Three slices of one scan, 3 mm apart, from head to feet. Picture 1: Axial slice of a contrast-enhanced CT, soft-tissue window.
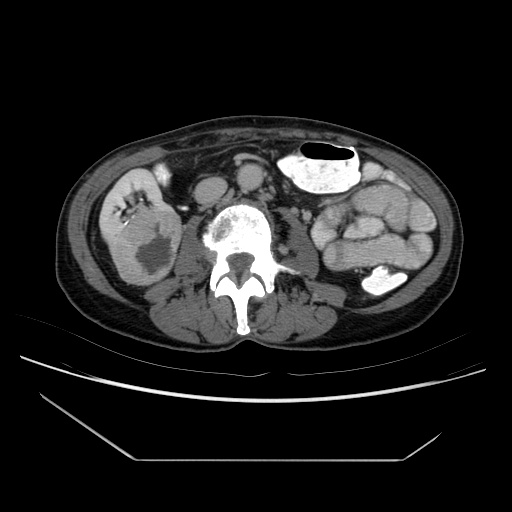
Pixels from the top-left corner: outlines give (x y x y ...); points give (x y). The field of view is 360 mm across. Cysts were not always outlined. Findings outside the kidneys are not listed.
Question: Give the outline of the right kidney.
Answer: Outline (133 168 146 168 158 183 165 202 173 209 147 206 135 210 115 234 110 253 101 237 98 223 103 198 123 174).
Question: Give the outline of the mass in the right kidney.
Answer: Outline (146 207 172 209 179 216 181 237 170 271 158 281 148 285 126 283 119 276 110 251 115 235 136 210), 6.2 × 4.6 cm.
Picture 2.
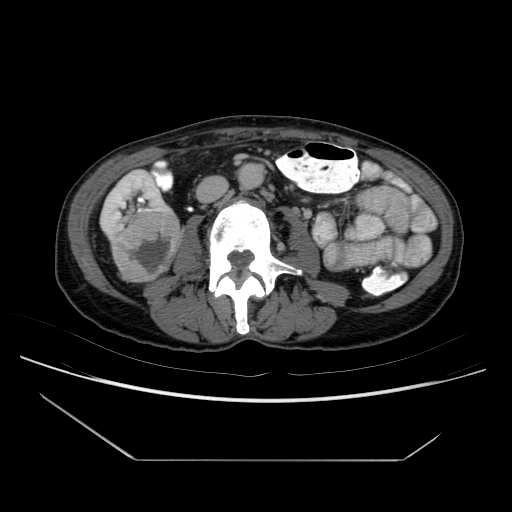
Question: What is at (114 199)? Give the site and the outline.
Answer: Right kidney; outline (142 168 154 178 165 202 173 210 146 208 135 213 117 231 110 246 99 224 103 200 119 178).
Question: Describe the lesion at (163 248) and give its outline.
Answer: Mass in the right kidney, 6.0 cm in long axis; outline (142 210 173 211 181 228 181 237 169 269 147 282 125 281 119 276 111 251 117 232 134 213).
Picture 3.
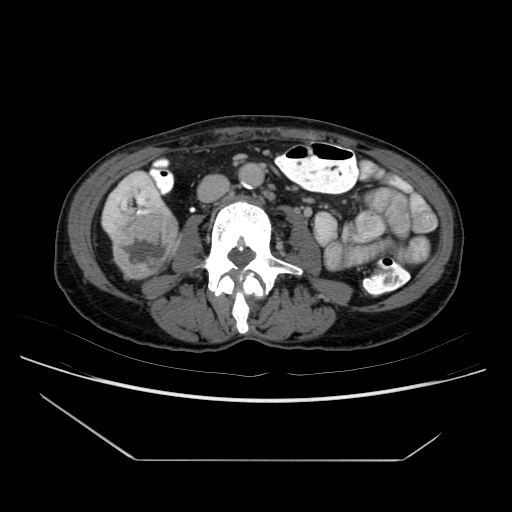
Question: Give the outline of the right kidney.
Answer: Outline (134 171 144 171 153 180 172 213 155 209 135 214 118 230 112 249 111 242 100 223 104 202 124 176).
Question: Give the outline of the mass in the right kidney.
Answer: Outline (149 210 173 214 178 226 179 240 164 270 142 279 126 279 113 258 113 244 118 231 135 214), 5.7 × 4.2 cm.
Pathology of the mass in the right kidney: clear cell renal cell carcinoma.